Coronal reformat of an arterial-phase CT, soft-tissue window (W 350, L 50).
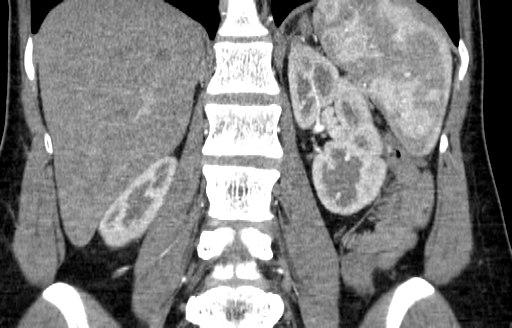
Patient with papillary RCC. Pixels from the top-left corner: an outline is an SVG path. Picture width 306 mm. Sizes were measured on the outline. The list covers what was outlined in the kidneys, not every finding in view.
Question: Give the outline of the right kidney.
Answer: Outline M163 157H175L177 166L171 185L161 208L159 209L146 231L141 237L118 248H111L104 243L99 233V224L108 206L127 187L129 182L157 159Z.
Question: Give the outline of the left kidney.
Answer: Outline M295 44H305L318 50L334 65L341 76L345 77L358 88L367 103L370 118L382 142L380 156L385 163L384 181L374 200L352 214L330 212L317 195L312 180V162L316 150L331 138L322 126L323 121H318L305 129L300 126L295 118L289 86V57L291 48Z, 108 mm in long axis.